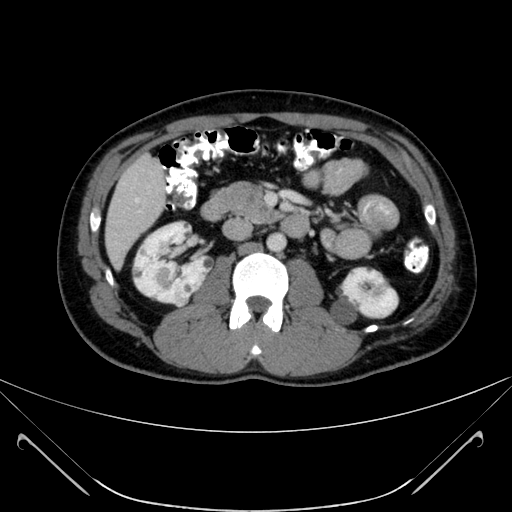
Picture 1: Venous-phase CT, axial slice, soft-tissue window.
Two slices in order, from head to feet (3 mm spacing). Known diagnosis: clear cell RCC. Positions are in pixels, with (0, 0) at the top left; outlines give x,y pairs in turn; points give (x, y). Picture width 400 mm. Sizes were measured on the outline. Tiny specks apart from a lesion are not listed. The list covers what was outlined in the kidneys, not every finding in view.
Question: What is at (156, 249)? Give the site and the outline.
Answer: Right kidney, 6.7 cm in long axis; outline (176,221,186,221,184,228,190,224,197,242,176,259,182,264,199,251,208,256,203,265,210,269,199,288,180,306,142,295,134,285,132,273,133,258,144,237,157,228).
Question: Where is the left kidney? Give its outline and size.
Answer: Outline (367,267,369,272,372,268,387,278,396,291,398,300,396,308,390,315,371,318,358,312,357,304,343,294,339,287,351,269), 4.8 cm in long axis.
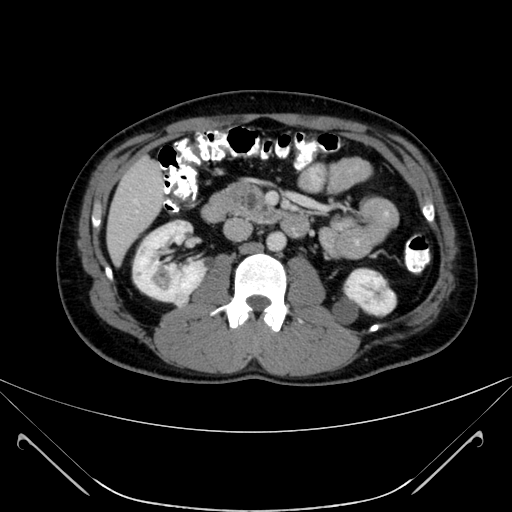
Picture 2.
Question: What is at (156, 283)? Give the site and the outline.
Answer: Right kidney, 6.8 × 5.9 cm; outline (176,219,191,223,192,234,197,241,190,248,172,244,170,246,174,250,173,259,181,262,187,254,199,254,204,258,203,264,207,269,202,281,188,300,181,300,179,302,179,306,152,299,141,293,132,279,133,256,143,237).
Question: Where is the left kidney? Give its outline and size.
Answer: Outline (367,268,383,276,396,295,394,309,378,317,367,314,345,296,344,284,351,271), 4.4 cm in long axis.